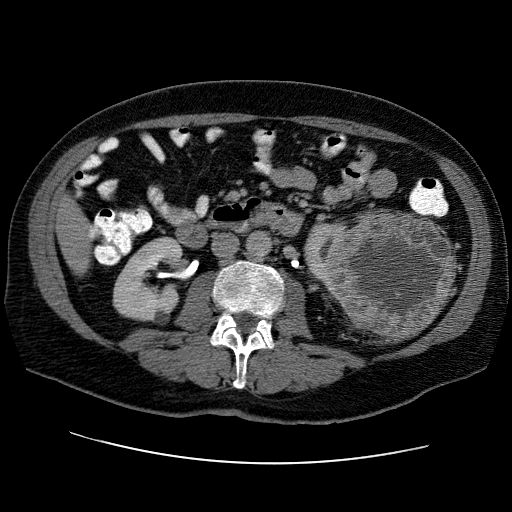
Axial slice of a contrast-enhanced CT (delayed phase), soft-tissue window.
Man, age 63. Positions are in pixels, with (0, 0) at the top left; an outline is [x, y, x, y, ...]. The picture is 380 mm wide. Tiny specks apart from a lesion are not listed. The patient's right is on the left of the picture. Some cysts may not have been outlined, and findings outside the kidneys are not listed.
The right kidney is seen (6.9 × 4.8 cm); outline [156, 238, 174, 238, 181, 250, 180, 267, 175, 276, 157, 277, 158, 271, 170, 270, 168, 265, 161, 262, 155, 270, 150, 271, 151, 276, 144, 281, 160, 289, 168, 283, 175, 284, 178, 296, 176, 304, 169, 313, 157, 309, 153, 320, 141, 320, 118, 313, 112, 300, 113, 289, 127, 261, 140, 248]. The left kidney is seen; outline [338, 223, 345, 229, 332, 239, 323, 256, 325, 286, 308, 271, 303, 249, 313, 224]. The picture shows a left renal mass, 10.1 cm in long axis; outline [368, 210, 400, 211, 434, 221, 440, 226, 441, 234, 448, 238, 455, 256, 456, 273, 445, 305, 436, 318, 418, 333, 398, 342, 354, 327, 341, 305, 328, 292, 325, 282, 324, 257, 329, 243, 340, 232, 356, 224, 358, 214].
Pathology of the left renal mass: clear cell renal cell carcinoma.